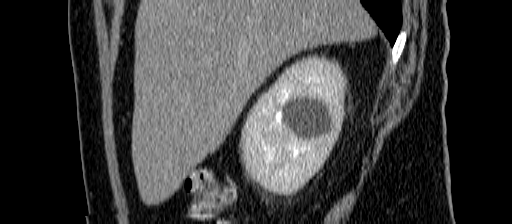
Sagittal reformat of a delayed-phase CT, soft-tissue window.
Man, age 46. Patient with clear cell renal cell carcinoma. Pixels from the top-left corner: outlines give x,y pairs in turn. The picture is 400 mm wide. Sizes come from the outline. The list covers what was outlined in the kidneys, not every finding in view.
The right kidney is seen; outline (308,54,321,54,337,61,347,77,345,116,339,136,322,169,299,191,288,197,273,194,252,181,245,172,239,145,244,122,253,102,271,85,278,74). The picture shows a cyst in the middle part of the right kidney, 43 mm in long axis; outline (292,96,318,96,328,106,332,119,332,129,321,137,312,137,308,140,299,139,282,120,284,103).